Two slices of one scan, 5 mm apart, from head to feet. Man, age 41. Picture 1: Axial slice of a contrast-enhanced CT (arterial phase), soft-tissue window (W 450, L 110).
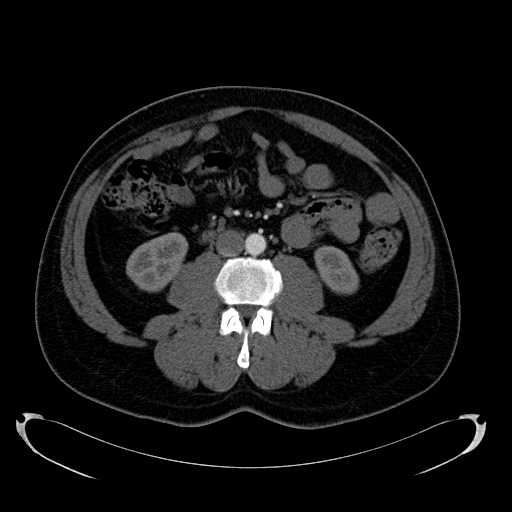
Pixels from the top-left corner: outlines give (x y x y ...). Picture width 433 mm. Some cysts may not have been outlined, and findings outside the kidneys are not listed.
The picture shows the right kidney, 5.9 × 4.1 cm, mean 70 HU; outline (169 232 184 235 187 249 176 276 159 291 150 292 138 288 126 272 127 261 132 251 145 242). Left kidney: 5.0 × 3.0 cm, about 70 HU; outline (318 247 336 247 348 255 358 278 356 292 347 294 336 293 320 279 314 258 314 252).
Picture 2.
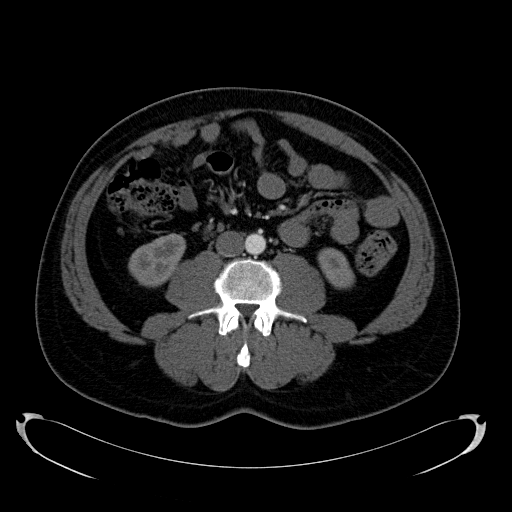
The picture shows the right kidney, 5.5 cm in long axis, mean 70 HU; outline (169 233 182 235 185 242 184 253 169 279 158 286 139 284 131 275 128 267 130 256 134 250). Left kidney: 4.1 cm in long axis, mean 75 HU; outline (326 247 331 247 340 251 344 255 354 274 355 280 352 286 346 288 337 288 328 282 320 269 318 263 318 253 320 249).